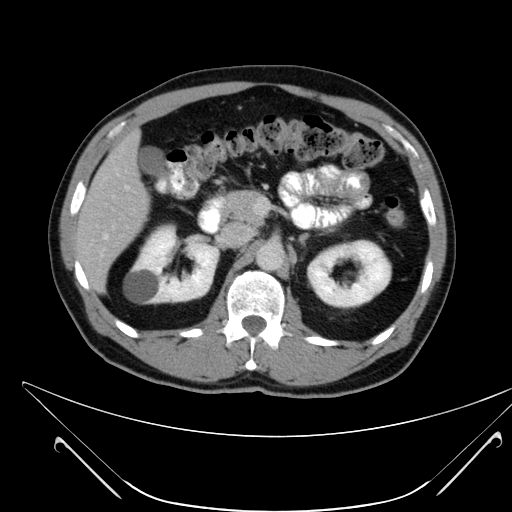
Venous-phase CT, axial slice, soft-tissue window (W 350, L 50).
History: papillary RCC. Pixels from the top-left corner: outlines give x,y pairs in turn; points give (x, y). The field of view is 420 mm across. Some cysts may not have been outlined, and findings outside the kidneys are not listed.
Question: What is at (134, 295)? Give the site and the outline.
Answer: Right renal cyst, 31 mm in long axis, averaging 15 HU; outline (140,269,147,269,154,272,157,276,159,282,158,290,153,298,144,303,135,303,126,298,123,292,123,283,125,276,128,272).
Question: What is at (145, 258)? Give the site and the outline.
Answer: Right kidney; outline (167,223,175,224,179,238,199,236,218,249,218,263,210,289,201,297,186,302,146,303,159,290,158,276,148,268,130,271,145,237,156,227).
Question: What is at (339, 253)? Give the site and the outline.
Answer: Left kidney, 71 × 56 mm; outline (348,240,370,240,378,244,391,264,391,275,386,288,368,303,356,307,340,308,322,301,308,282,306,271,308,263,319,251).